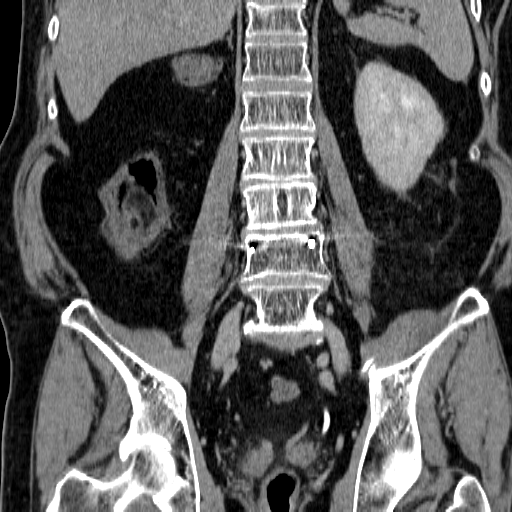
Delayed-phase CT, coronal reformat, soft-tissue window.
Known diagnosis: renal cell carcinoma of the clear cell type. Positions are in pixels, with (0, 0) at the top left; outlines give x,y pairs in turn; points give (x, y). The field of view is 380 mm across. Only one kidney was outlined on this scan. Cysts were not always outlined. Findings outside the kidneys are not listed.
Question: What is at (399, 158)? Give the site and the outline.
Answer: Left kidney, 101 × 64 mm; outline (368,62,384,62,419,81,433,98,444,121,443,137,415,183,403,193,397,193,380,183,363,152,355,120,354,98,357,75).